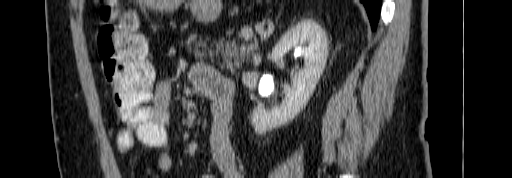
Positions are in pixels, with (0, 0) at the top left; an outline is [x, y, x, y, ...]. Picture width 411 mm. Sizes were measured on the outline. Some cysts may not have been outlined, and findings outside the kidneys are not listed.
- Left kidney: outline [302, 19, 313, 19, 324, 28, 329, 42, 325, 67, 302, 111, 289, 124, 265, 133, 256, 133, 249, 116, 260, 101, 268, 104, 265, 73, 271, 72, 279, 83, 285, 79, 288, 81, 290, 76, 287, 69, 295, 63, 289, 52, 285, 57, 285, 67, 282, 68, 276, 67, 268, 56, 281, 34]
Contrast-enhanced CT (delayed phase), sagittal reformat, soft-tissue window.